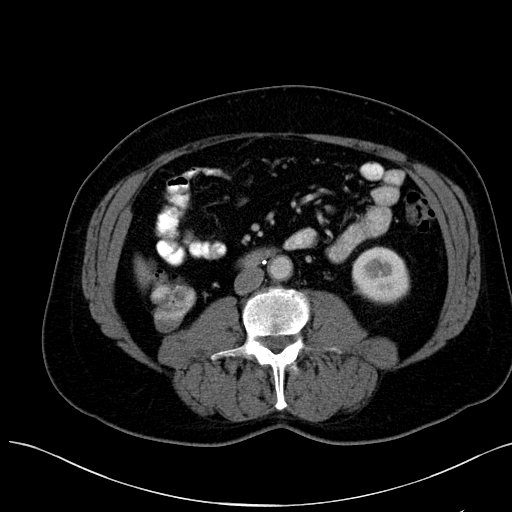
Picture 1: Contrast-enhanced CT, axial slice, soft-tissue window (W 400, L 90).
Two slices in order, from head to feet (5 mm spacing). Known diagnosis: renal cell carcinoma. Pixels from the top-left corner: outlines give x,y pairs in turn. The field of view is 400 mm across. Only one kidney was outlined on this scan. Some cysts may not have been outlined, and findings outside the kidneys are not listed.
The left kidney is seen (49 mm in long axis); outline (375,247,396,252,403,260,408,272,408,293,402,299,390,303,377,303,358,294,351,274,352,265,361,253).
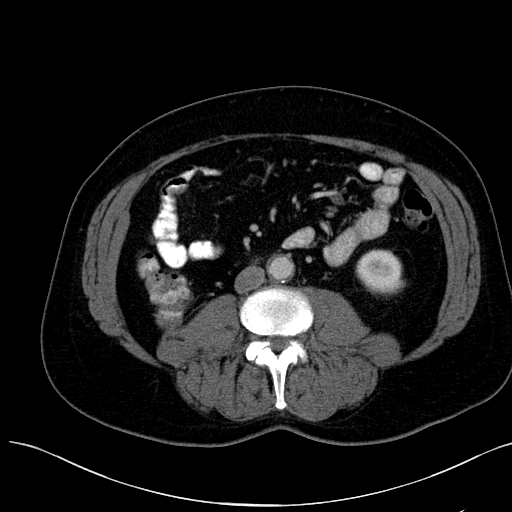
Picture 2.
Left kidney: 41 × 36 mm, averaging 145 HU; outline (383,250,396,255,401,264,401,277,404,282,400,291,385,295,373,293,366,289,355,271,358,260,364,253).